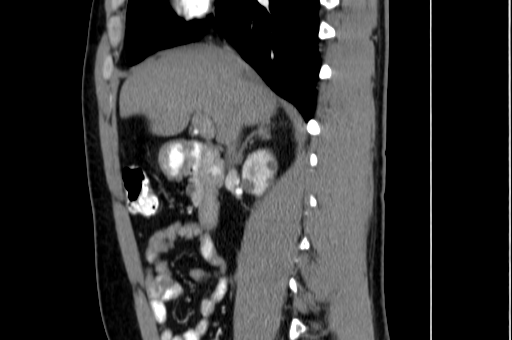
TECHNIQUE: Arterial-phase CT, sagittal reformat, soft-tissue window (W 350, L 50).
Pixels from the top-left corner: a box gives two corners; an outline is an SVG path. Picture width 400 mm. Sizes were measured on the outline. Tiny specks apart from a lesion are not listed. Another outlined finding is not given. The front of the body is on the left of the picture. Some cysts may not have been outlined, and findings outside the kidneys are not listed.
FINDINGS:
1. Cyst in the right kidney: 1.3 × 1.0 cm, averaging 25 HU; outline M241 180H251L254 185L252 192L244 191L240 186Z.
2. The right kidney is seen (3.8 × 2.6 cm, mean 115 HU); outline M256 150H268L275 157V160H267L265 165L267 168L275 170L276 168L275 174L273 179L268 180L269 184L265 191L260 196H256L252 193L255 185L251 180L247 178L242 179L241 177L242 166L250 153Z.
3. The picture shows a cyst in the upper pole of the right kidney, 0.9 × 0.9 cm; box x1=266 y1=161 x2=276 y2=169.